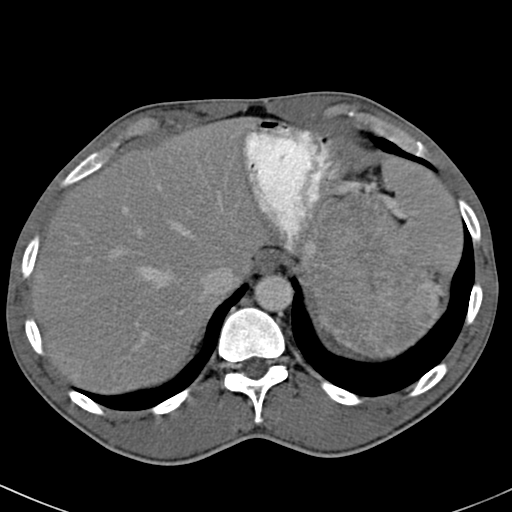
Picture 1: Axial slice of a contrast-enhanced CT, soft-tissue window (W 450, L 110).
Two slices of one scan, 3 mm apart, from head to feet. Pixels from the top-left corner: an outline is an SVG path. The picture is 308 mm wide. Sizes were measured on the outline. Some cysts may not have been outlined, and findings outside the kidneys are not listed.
- Region outlined for the mass in the left kidney: outline M350 192L383 197L400 224L397 237L401 246L416 261L434 269L442 279H448L443 311L427 331L392 357L363 359L341 352L332 341L320 333L310 312L299 277V256L307 239L308 223L314 208L324 199L343 197Z
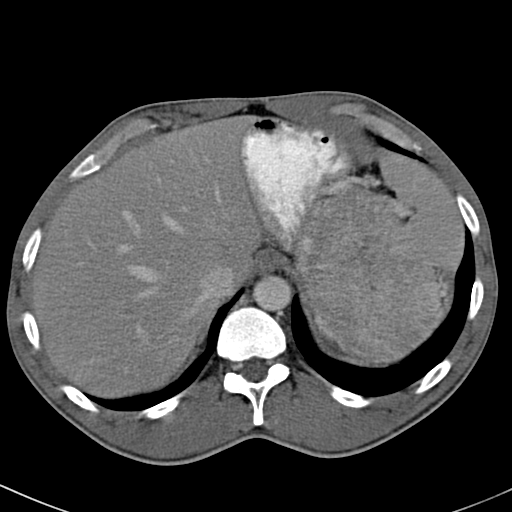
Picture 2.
- Region outlined for the mass in the left kidney: outline M345 182L357 183L368 190L383 193L392 198L395 212L405 223V236L411 246L437 266L453 274L449 307L427 338L402 358L387 364L352 362L336 354L333 345L324 342L319 337L312 315L305 307L299 286L294 255L302 237L303 219L313 201L318 198L333 195Z
The mass in the left kidney proved to be chromophobe RCC.